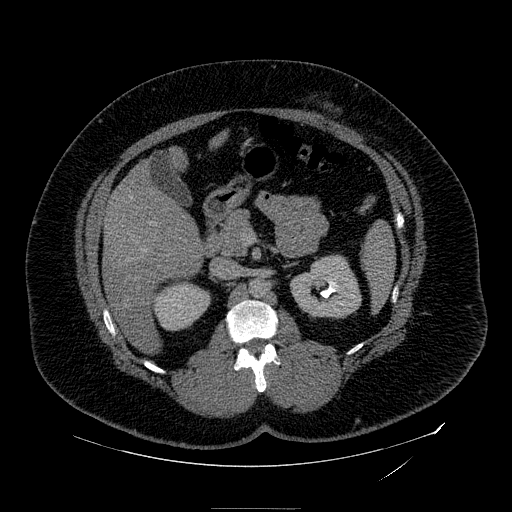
Picture 1: Axial slice of a contrast-enhanced CT, soft-tissue window.
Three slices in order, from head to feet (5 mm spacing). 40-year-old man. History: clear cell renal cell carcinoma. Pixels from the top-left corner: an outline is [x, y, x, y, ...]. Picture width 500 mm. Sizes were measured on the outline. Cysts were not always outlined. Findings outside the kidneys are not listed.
The picture shows the right kidney, 59 × 45 mm; outline [188, 282, 209, 291, 209, 306, 191, 326, 171, 331, 164, 329, 154, 313, 153, 300, 163, 287]. The picture shows the left kidney, 74 × 65 mm; outline [339, 254, 345, 257, 355, 276, 361, 295, 361, 304, 354, 312, 342, 318, 310, 316, 297, 305, 290, 291, 290, 281, 293, 277, 309, 271, 311, 264, 320, 257].
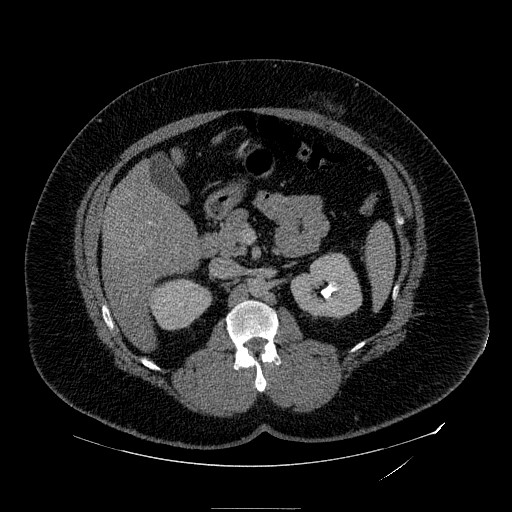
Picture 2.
Right kidney: 63 mm in long axis; outline [186, 278, 210, 290, 212, 297, 210, 305, 187, 327, 163, 329, 151, 312, 151, 290, 165, 281]. The left kidney is seen (74 × 66 mm); outline [331, 252, 348, 257, 359, 283, 362, 302, 355, 311, 341, 318, 312, 316, 300, 309, 294, 299, 290, 282, 293, 277, 308, 272, 314, 260].
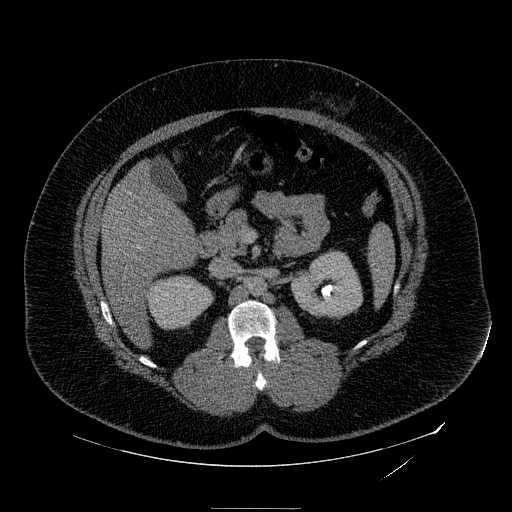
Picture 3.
The right kidney is seen (66 × 54 mm); outline [186, 275, 209, 287, 213, 294, 213, 302, 186, 327, 161, 328, 148, 308, 148, 290, 158, 279]. The left kidney is seen (74 × 68 mm); outline [330, 250, 339, 250, 349, 257, 362, 288, 361, 306, 339, 318, 314, 316, 302, 309, 290, 287, 293, 277, 308, 269, 320, 254].